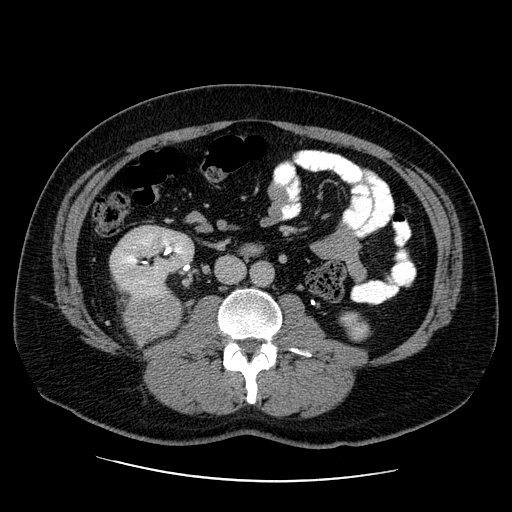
Picture 1: Axial slice of a contrast-enhanced CT (delayed phase), soft-tissue window (W 360, L 60).
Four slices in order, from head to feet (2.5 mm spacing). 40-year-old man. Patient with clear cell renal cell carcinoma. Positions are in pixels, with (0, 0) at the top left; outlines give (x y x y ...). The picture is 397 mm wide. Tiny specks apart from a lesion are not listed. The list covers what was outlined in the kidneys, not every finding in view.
FINDINGS:
1. Right kidney: 7.0 cm in long axis, averaging 130 HU; outline (155 224 188 234 194 248 191 267 185 275 168 275 165 282 171 290 128 299 116 288 110 275 108 259 113 248 127 232 139 225).
2. The picture shows the edge of the region outlined for the tumor in the right kidney, outline (171 290 182 304 181 323 169 335 137 347 122 325 121 313 125 303 132 297).
3. Left kidney: 2.9 × 1.9 cm, about 85 HU; outline (340 312 359 312 369 325 369 337 358 341 349 339 339 322).
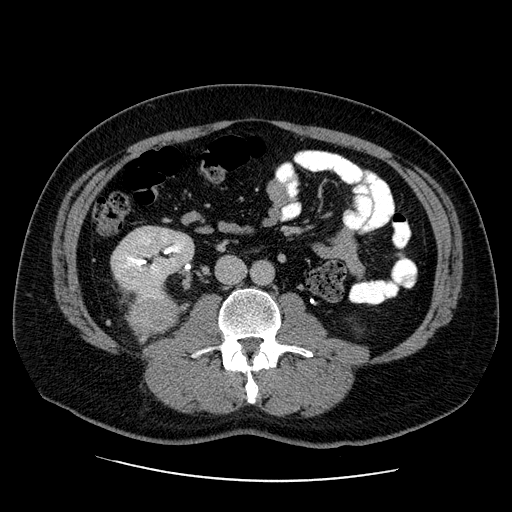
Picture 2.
FINDINGS:
1. Right kidney: 6.9 cm in long axis, about 130 HU; outline (157 225 190 235 194 246 191 267 183 275 176 273 167 277 164 283 166 293 160 291 134 297 121 290 113 278 110 255 120 240 136 227).
2. The outer part of the region outlined for the tumor in the right kidney is seen; outline (160 292 167 294 178 307 177 323 162 334 150 337 140 343 125 318 129 304 139 296).
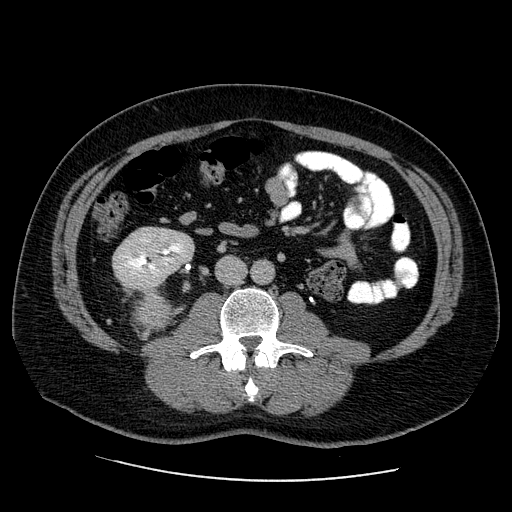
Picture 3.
FINDINGS:
1. The picture shows the edge of the region outlined for the tumor in the right kidney, outline (155 294 162 296 169 301 173 309 170 323 162 330 152 332 146 339 140 339 133 328 131 320 134 302 149 295).
2. Right kidney: 6.8 × 5.4 cm, averaging 130 HU; outline (158 226 182 231 191 236 194 245 191 267 184 273 176 271 168 276 160 288 160 295 143 297 137 291 125 289 113 274 113 252 138 227).
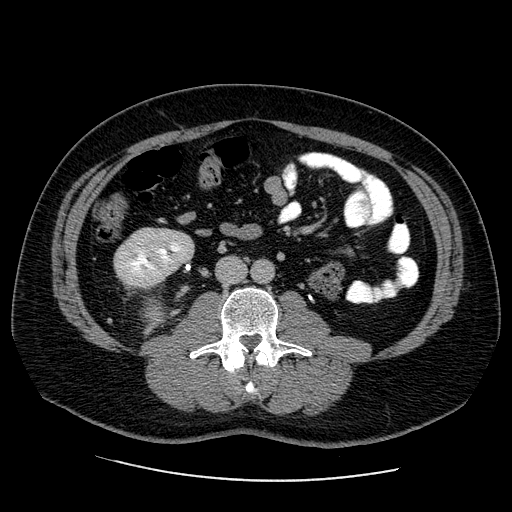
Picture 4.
FINDINGS:
1. The outer part of the region outlined for the tumor in the right kidney is seen; outline (152 297 161 301 165 309 164 319 160 324 154 327 151 325 145 326 138 311 142 307 143 302 145 299).
2. The right kidney is seen (6.6 × 4.6 cm, about 130 HU); outline (147 226 164 227 190 235 194 246 190 265 185 269 181 266 152 290 127 287 116 277 112 261 114 252 135 230).